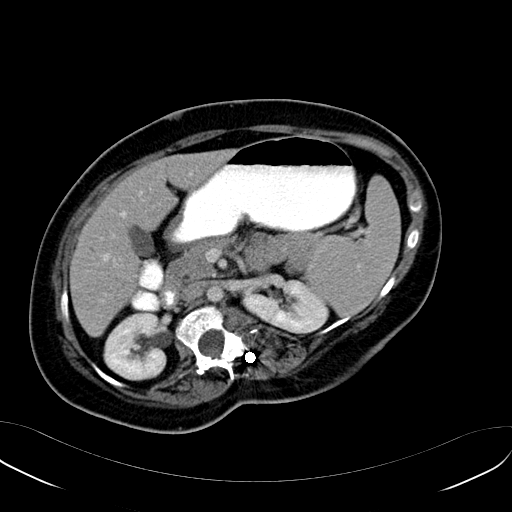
Picture 1: Axial slice of a contrast-enhanced CT (venous phase), soft-tissue window (W 400, L 90).
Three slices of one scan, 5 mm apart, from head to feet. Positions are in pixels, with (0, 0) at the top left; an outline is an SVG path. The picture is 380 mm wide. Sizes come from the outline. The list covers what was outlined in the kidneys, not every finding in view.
- Right kidney: 5.3 × 4.8 cm; outline M154 314L160 329L152 341L165 354L166 361L163 370L153 377L137 380L127 379L113 372L104 359L105 343L111 331L130 315Z
- Left kidney: 6.4 cm in long axis; outline M296 280L323 301L327 308V316L314 330L293 332L249 311L244 304V298L250 292L267 296L276 291V284Z
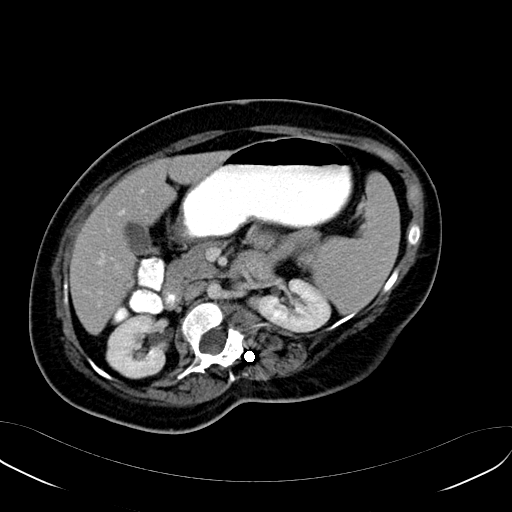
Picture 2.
- Right kidney: 4.9 × 4.7 cm; outline M147 315L155 317L162 329L151 338L147 336L142 345L147 349L152 341L165 342V362L155 374L138 378L127 377L106 361L107 342L118 325L132 316Z
- Left kidney: 6.1 × 3.9 cm; outline M292 279H300L319 291L329 305L330 311L326 321L309 331L299 332L268 320L251 306L250 299L279 291V296L283 297L285 292L279 289Z
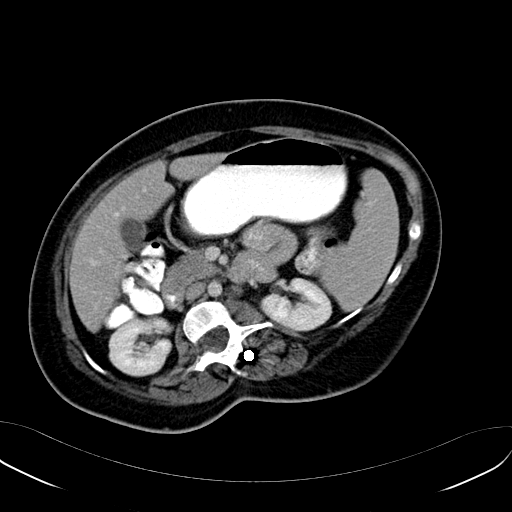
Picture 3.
- Right kidney: 5.2 × 4.4 cm; outline M135 318H163L168 324V331L164 335L171 347L160 369L154 373L135 376L113 366L109 359L108 345L114 330Z
- Left kidney: 5.3 cm in long axis, about 185 HU; outline M300 278L321 289L330 303L331 310L322 324L311 329L297 330L267 316L261 308L262 299L278 292L291 301L295 300V295L283 288L291 279Z